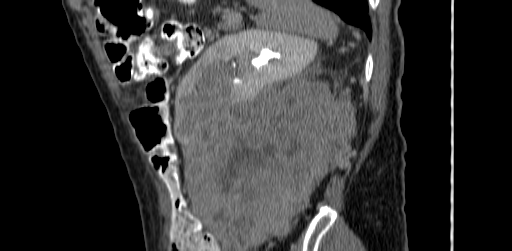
TECHNIQUE: Contrast-enhanced CT (delayed phase), sagittal reformat, soft-tissue window (W 450, L 110).
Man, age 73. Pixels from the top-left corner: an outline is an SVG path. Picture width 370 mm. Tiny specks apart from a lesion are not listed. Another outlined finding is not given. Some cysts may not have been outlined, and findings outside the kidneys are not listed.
FINDINGS: Left kidney: outline M247 28L303 36L317 43V51L312 61L292 77L266 83L254 92H244L232 84L227 75L208 73L198 80L194 89L174 110L178 83L217 38Z.